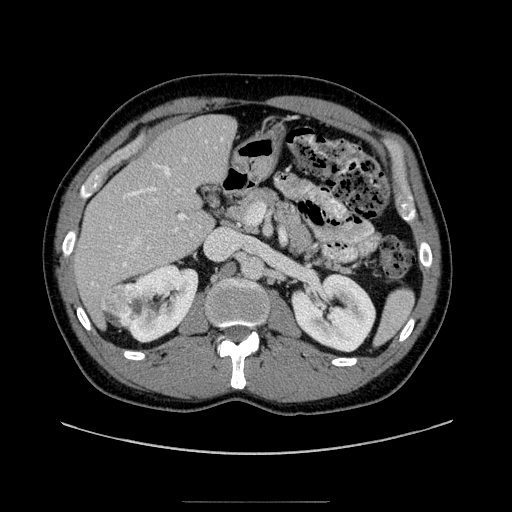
Picture 1: Contrast-enhanced CT, axial slice, soft-tissue window (W 360, L 60).
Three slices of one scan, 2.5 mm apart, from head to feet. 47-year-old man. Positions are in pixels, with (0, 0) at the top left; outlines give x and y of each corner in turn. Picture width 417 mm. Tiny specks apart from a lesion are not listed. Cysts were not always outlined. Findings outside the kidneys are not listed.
- Region outlined for the mass in the right kidney: <outline>131 283 144 292 146 298 145 311 141 316 125 326 115 325 105 316 101 308 100 297 104 290 112 286</outline>
- Right kidney: <outline>167 265 195 270 198 279 190 307 176 327 149 342 135 340 123 326 141 316 146 311 147 298 141 288 132 283 140 276</outline>
- Left kidney: 71 × 59 mm; <outline>340 274 353 280 366 291 375 309 375 318 362 343 352 351 338 350 320 343 301 328 292 305 293 292 300 290 310 293 327 276</outline>
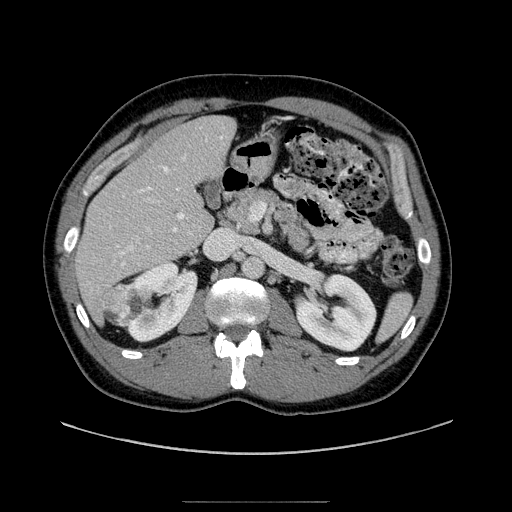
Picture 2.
- Region outlined for the mass in the right kidney: <outline>119 284 133 284 145 294 145 309 137 318 124 326 111 322 105 318 101 305 105 292</outline>
- Right kidney: mean 150 HU; <outline>166 262 176 263 180 270 192 271 197 278 196 287 188 308 176 326 154 339 144 342 134 340 124 327 142 314 147 297 141 289 130 283 134 277</outline>
- Left kidney: 68 mm in long axis; <outline>332 274 342 274 352 279 366 291 376 310 371 330 363 343 354 350 347 351 322 343 305 331 297 320 296 297 309 298 314 294 321 296 321 286</outline>
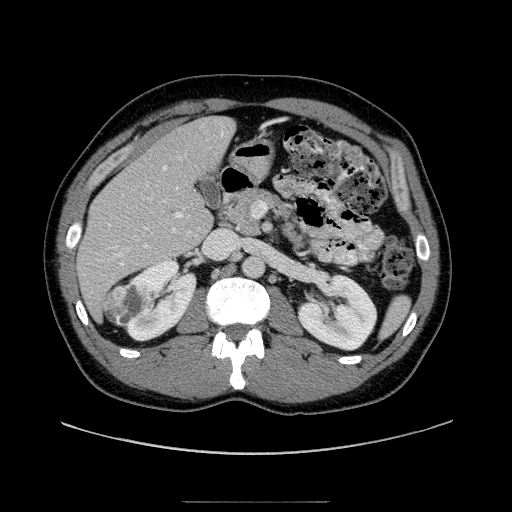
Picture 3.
- Region outlined for the mass in the right kidney: <outline>132 284 144 294 145 307 127 325 123 326 116 324 105 316 103 302 107 294 115 286</outline>
- Right kidney: <outline>159 262 177 262 180 270 194 274 196 281 187 307 180 320 167 331 145 341 135 340 123 327 145 308 146 296 134 284 127 284 137 274</outline>
- Left kidney: 65 × 58 mm; <outline>338 274 352 279 361 286 376 309 376 319 372 330 364 343 351 350 321 342 302 326 298 317 300 304 313 296 321 295 321 287 329 282 332 275</outline>
Pathology of the mass in the right kidney: clear cell renal cell carcinoma.